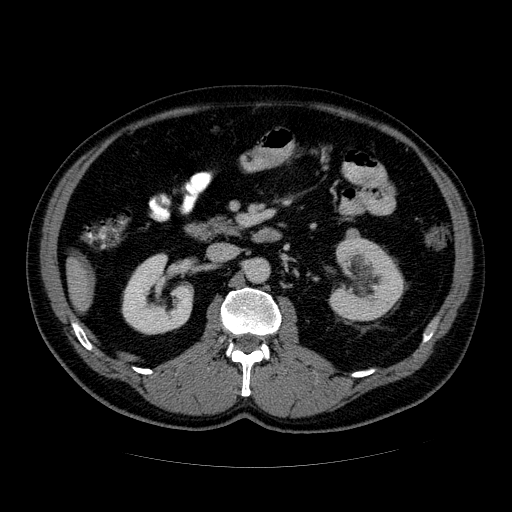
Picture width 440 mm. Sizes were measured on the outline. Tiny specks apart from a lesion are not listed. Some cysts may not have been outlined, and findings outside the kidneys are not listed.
FINDINGS:
1. Right kidney: 72 × 61 mm.
2. The edge of the tumor in the left kidney (part 1 of 2) is seen (13 × 11 mm).
3. The picture shows the edge of the tumor in the left kidney (part 2 of 2), 14 mm in long axis.
4. The picture shows the left kidney, 75 × 68 mm.
Axial slice of a contrast-enhanced CT (venous phase), soft-tissue window.